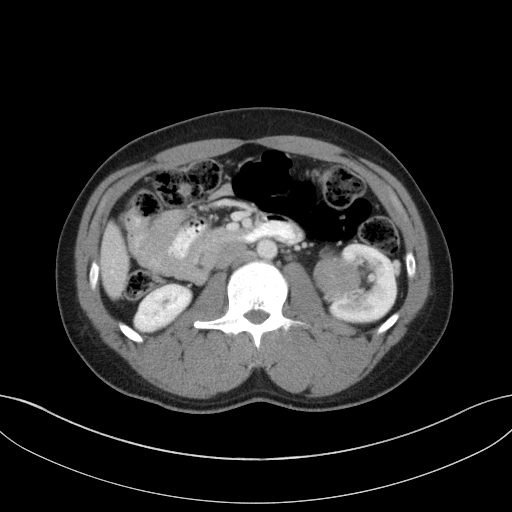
Picture 1: Axial slice of a contrast-enhanced CT (venous phase), soft-tissue window (W 400, L 50).
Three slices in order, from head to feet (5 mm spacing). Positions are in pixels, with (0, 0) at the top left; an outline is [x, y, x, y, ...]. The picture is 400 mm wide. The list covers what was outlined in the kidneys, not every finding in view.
FINDINGS:
1. Right kidney: 5.3 cm in long axis, about 190 HU; outline [168, 283, 177, 283, 191, 290, 192, 298, 189, 304, 171, 323, 153, 332, 143, 332, 134, 328, 133, 317, 137, 307, 152, 290].
2. Left renal mass: 4.1 × 3.4 cm, averaging 80 HU; outline [327, 252, 338, 254, 356, 266, 360, 281, 354, 297, 327, 301, 316, 287, 313, 272, 317, 262].
3. Left kidney: 6.5 cm in long axis; outline [351, 243, 372, 246, 392, 261, 396, 273, 394, 304, 385, 316, 369, 323, 349, 323, 333, 317, 328, 310, 328, 302, 349, 300, 358, 292, 361, 281, 359, 271, 353, 263, 339, 253].
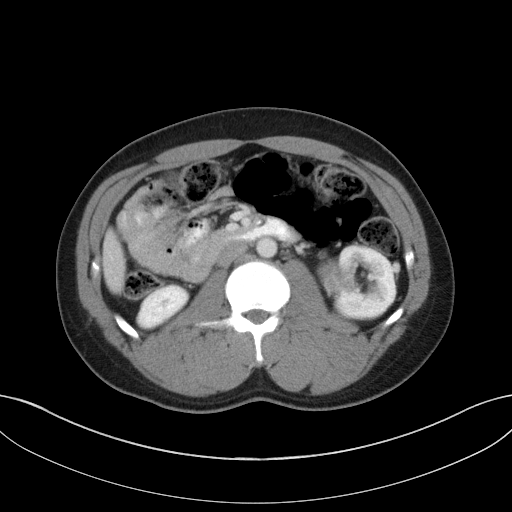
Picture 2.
FINDINGS:
1. The picture shows the right kidney, 4.8 × 2.5 cm, about 185 HU; outline [176, 284, 187, 290, 188, 298, 186, 304, 166, 322, 149, 329, 142, 328, 136, 324, 136, 317, 142, 300, 157, 288].
2. Edge of the left renal mass: 3.2 cm in long axis; outline [332, 259, 336, 259, 342, 267, 349, 270, 353, 283, 352, 288, 348, 291, 343, 291, 336, 296, 331, 296, 327, 295, 317, 274, 318, 267, 320, 263].
3. Left kidney: 6.1 × 5.3 cm; outline [349, 245, 370, 247, 385, 255, 392, 264, 396, 297, 382, 315, 372, 319, 350, 319, 334, 309, 333, 297, 348, 292, 354, 286, 349, 270, 336, 259].
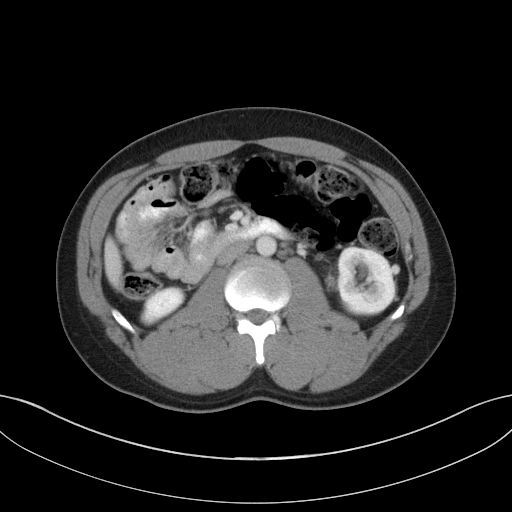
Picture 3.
FINDINGS:
1. The picture shows the right kidney, 4.1 cm in long axis; outline [169, 286, 176, 286, 182, 290, 184, 294, 184, 300, 177, 310, 156, 323, 148, 325, 140, 322, 140, 315, 144, 301, 149, 295].
2. The picture shows the outer part of the left renal mass, 1.6 × 0.9 cm; outline [329, 271, 335, 276, 336, 279, 336, 288, 335, 290, 328, 290, 325, 284, 325, 277].
3. The left kidney is seen (5.8 × 4.7 cm); outline [347, 247, 359, 247, 379, 252, 388, 259, 396, 282, 396, 295, 387, 308, 377, 314, 354, 315, 342, 307, 336, 291, 336, 265, 340, 252].
IMPRESSION: Pathology of the left renal mass: chromophobe RCC.